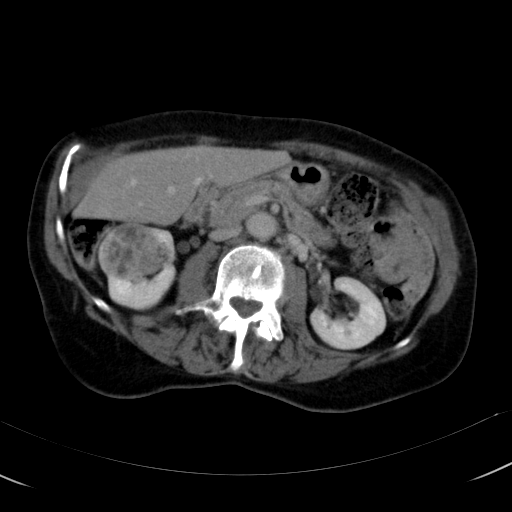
Picture 1: Venous-phase CT, axial slice, soft-tissue window (W 450, L 110).
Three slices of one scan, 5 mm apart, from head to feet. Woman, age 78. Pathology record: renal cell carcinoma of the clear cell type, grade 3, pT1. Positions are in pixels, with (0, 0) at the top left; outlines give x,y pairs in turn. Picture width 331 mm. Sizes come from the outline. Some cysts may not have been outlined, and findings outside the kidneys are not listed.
- Right renal mass: 4.3 × 3.8 cm, averaging 85 HU; outline (132,223,151,228,161,245,162,262,157,272,135,282,119,280,103,273,97,252,105,233,112,226)
- Right kidney: mean 180 HU; outline (147,226,161,228,171,233,175,249,175,276,165,295,156,305,145,310,126,308,112,301,108,294,107,276,135,283,160,269,162,245,157,234)
- Left kidney: 5.0 × 4.8 cm; outline (336,277,355,278,374,292,381,302,385,315,384,330,367,345,353,349,336,348,328,345,314,331,310,315,322,293,332,285)
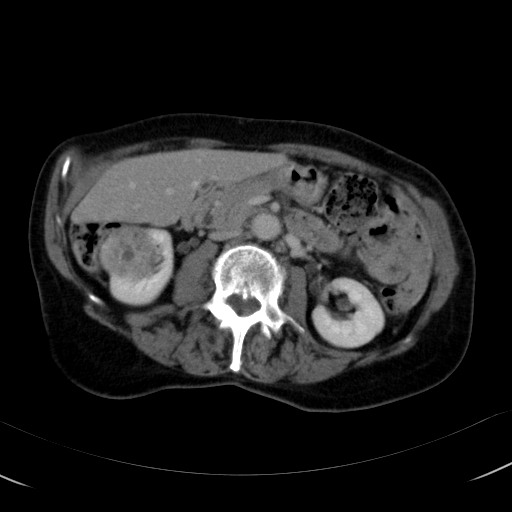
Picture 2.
- Right renal mass: 4.1 cm in long axis, mean 100 HU; outline (131,225,144,227,150,231,157,242,160,252,160,260,156,270,142,279,132,281,108,274,100,260,100,246,112,228)
- Right kidney: about 190 HU; outline (145,227,165,230,172,240,173,271,164,289,149,304,130,305,117,301,109,290,109,275,132,282,154,272,161,261,157,241)
- Left kidney: 4.8 × 4.6 cm; outline (334,278,353,278,363,284,383,311,382,331,361,346,348,348,332,345,321,338,313,324,312,311,319,293)
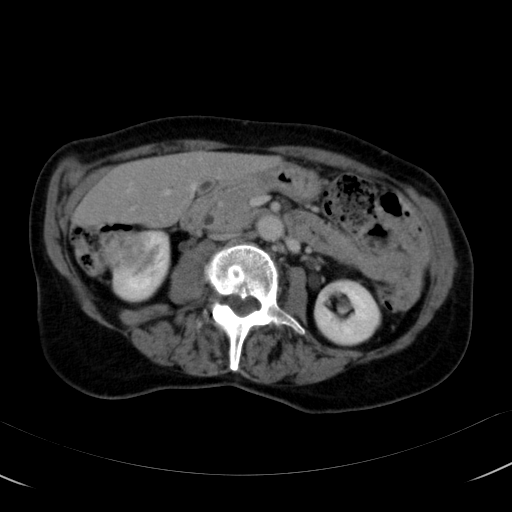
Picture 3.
- Right renal mass: 3.5 cm in long axis, mean 110 HU; outline (134,231,145,234,149,239,153,257,150,266,135,273,111,269,102,255,102,244,108,233)
- Right kidney: mean 185 HU; outline (139,231,164,231,168,235,171,252,165,281,145,301,131,303,118,298,111,288,110,269,135,274,150,266,154,257,150,239)
- Left kidney: 4.6 × 4.2 cm; outline (341,278,364,286,375,299,381,312,381,324,371,338,351,346,338,345,326,338,319,331,313,316,315,300,320,290,328,283)